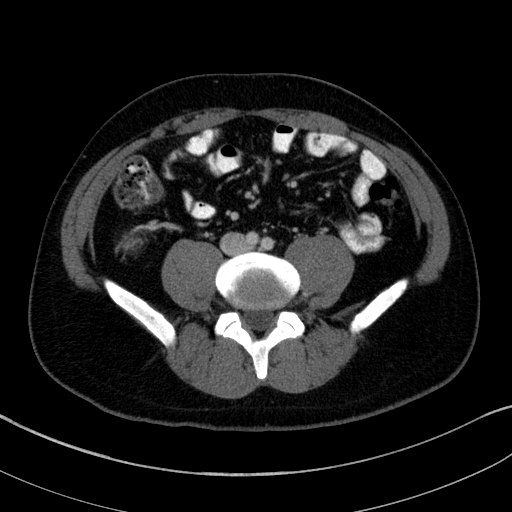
TECHNIQUE: Contrast-enhanced CT (venous phase), axial slice, soft-tissue window (W 450, L 110), mean of 3 thin slices.
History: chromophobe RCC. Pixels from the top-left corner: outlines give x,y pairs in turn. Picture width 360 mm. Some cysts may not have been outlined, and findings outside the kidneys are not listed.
FINDINGS: Outer part of the tumor in the right kidney: 2.2 cm in long axis; outline (139,229,144,230,144,233,141,233,139,231,137,235,141,238,145,239,143,244,134,251,125,251,122,248,117,247,118,243,121,240,123,236,130,230).